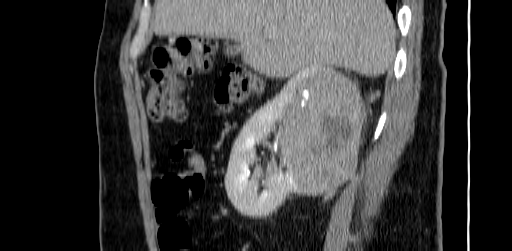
Sagittal reformat of a contrast-enhanced CT (delayed phase), soft-tissue window (W 360, L 60).
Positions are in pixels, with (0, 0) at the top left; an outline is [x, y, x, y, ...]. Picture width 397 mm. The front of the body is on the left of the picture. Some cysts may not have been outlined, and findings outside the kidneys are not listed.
The picture shows the right kidney, outline [311, 64, 324, 65, 288, 86, 277, 122, 276, 140, 280, 157, 295, 191, 276, 211, 263, 218, 240, 214, 226, 195, 224, 174, 234, 139, 252, 113, 275, 95, 289, 78]. The picture shows the region outlined for the tumor in the right kidney, outline [318, 68, 335, 68, 356, 81, 366, 117, 356, 170, 335, 192, 299, 195, 287, 175, 277, 140, 281, 109, 288, 87, 294, 81, 307, 76].
Tissue diagnosis of the tumor in the right kidney: clear cell renal cell carcinoma.